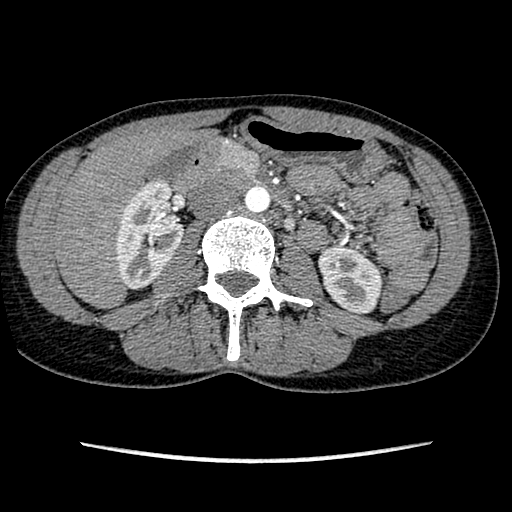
Picture 1: Axial slice of a contrast-enhanced CT (arterial phase), soft-tissue window (W 350, L 50).
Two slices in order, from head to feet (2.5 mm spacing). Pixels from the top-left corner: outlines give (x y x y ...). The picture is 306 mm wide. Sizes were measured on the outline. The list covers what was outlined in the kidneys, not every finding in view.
[{"finding": "right kidney", "details": "6.9 × 3.9 cm", "outline": "(160 178 171 188 176 215 183 228 181 241 160 274 144 288 130 289 120 279 115 260 115 237 120 213 128 198 144 182)"}, {"finding": "left kidney", "details": "4.7 × 3.3 cm", "outline": "(326 248 349 248 367 258 377 268 380 287 373 310 367 313 355 313 344 309 331 298 325 288 319 265 320 255)"}]
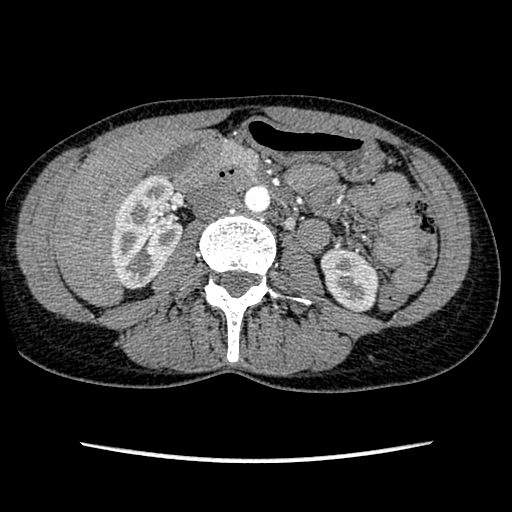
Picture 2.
[{"finding": "right kidney", "details": "7.2 × 4.2 cm", "outline": "(160 174 168 177 172 184 177 203 175 213 182 226 181 237 165 265 142 288 125 288 115 274 110 256 115 213 125 196 142 178)"}, {"finding": "left kidney", "details": "4.3 cm in long axis", "outline": "(345 250 357 253 374 268 378 284 370 309 357 311 346 308 330 293 321 266 321 258 326 251)"}]